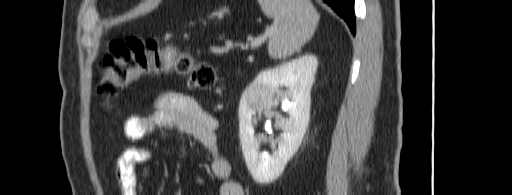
TECHNIQUE: Contrast-enhanced CT, sagittal reformat, soft-tissue window (W 400, L 40).
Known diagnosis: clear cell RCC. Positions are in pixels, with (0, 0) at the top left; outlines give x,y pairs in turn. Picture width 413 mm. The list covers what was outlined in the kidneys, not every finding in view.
FINDINGS:
1. The picture shows a mass in the left kidney, 28 × 24 mm, about 110 HU; outline (255,81,258,81,261,84,268,84,273,89,274,93,274,98,272,104,270,107,265,110,249,110,241,101,241,96,245,87,249,84,254,82).
2. Left kidney: outline (311,53,316,57,318,63,311,87,310,119,307,132,286,164,282,175,269,184,262,185,252,179,243,157,239,137,240,100,250,111,265,111,270,107,275,97,274,90,268,83,257,80,252,82,254,78,264,68,273,68,289,59).